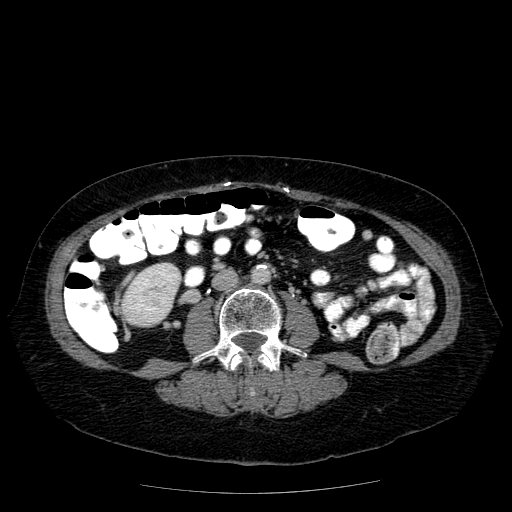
Picture 1: Axial slice of a contrast-enhanced CT (delayed phase), soft-tissue window (W 400, L 90).
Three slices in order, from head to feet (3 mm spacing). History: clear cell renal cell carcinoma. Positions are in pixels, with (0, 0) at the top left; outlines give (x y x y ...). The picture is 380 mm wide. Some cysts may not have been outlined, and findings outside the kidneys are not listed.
FINDINGS: Right kidney: 56 × 37 mm; outline (157 263 170 263 178 267 181 282 166 318 147 327 128 324 122 315 121 302 133 276).
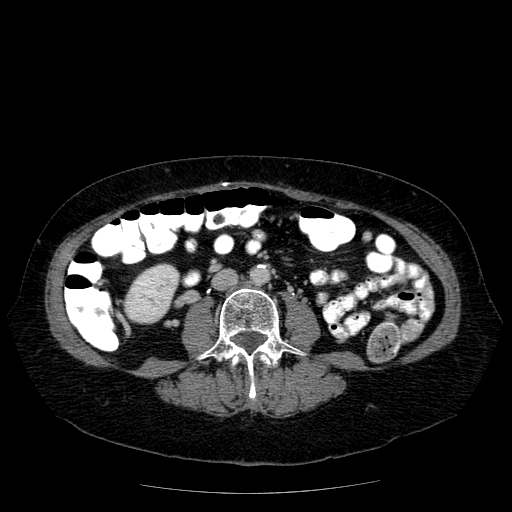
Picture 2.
FINDINGS: The picture shows the right kidney, 52 mm in long axis; outline (158 264 174 266 179 273 179 282 164 316 152 323 131 321 124 312 123 303 135 276).
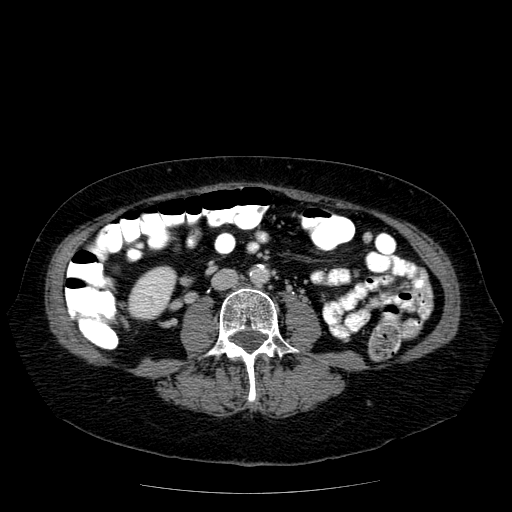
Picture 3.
FINDINGS: Right kidney: 47 × 30 mm; outline (161 266 170 267 176 274 176 282 170 299 163 311 151 319 138 319 131 316 128 312 127 301 131 288 136 280 153 268).